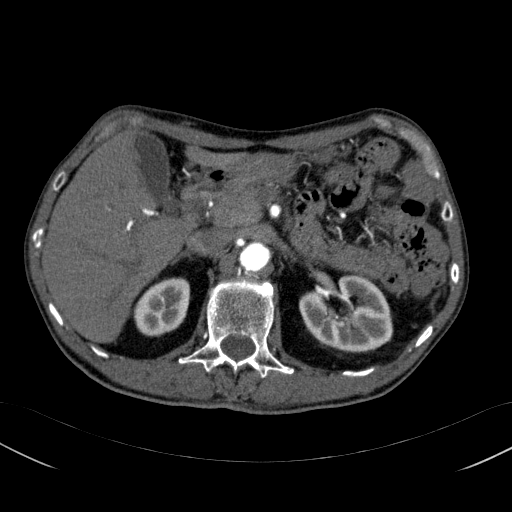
Picture 1: Arterial-phase CT, axial slice, soft-tissue window (W 450, L 110), mean of 3 thin slices.
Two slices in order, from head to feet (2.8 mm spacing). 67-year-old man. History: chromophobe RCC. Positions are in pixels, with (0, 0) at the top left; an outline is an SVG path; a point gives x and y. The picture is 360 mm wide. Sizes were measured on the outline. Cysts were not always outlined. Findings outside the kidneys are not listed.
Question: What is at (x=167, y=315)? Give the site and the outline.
Answer: Right kidney, 4.9 × 3.4 cm; outline M164 279H186L189 285V302L182 321L175 329L160 335L142 333L134 320V309L142 294Z.
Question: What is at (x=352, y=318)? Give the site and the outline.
Answer: Left kidney, 7.0 × 5.4 cm; outline M342 276L363 277L384 295L393 332L381 346L367 351H345L327 346L307 329L299 307L302 296L327 286L337 287L338 280Z.
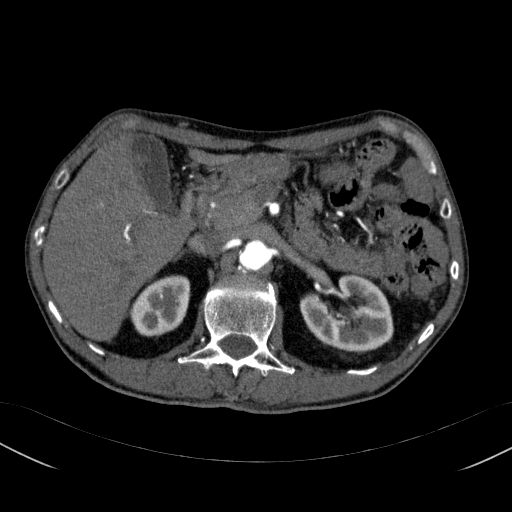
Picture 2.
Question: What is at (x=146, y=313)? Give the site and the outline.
Answer: Right kidney, 5.2 × 3.5 cm; outline M179 275L187 277L190 286L186 314L173 330L158 335L148 336L136 331L130 312L139 293L163 277Z.
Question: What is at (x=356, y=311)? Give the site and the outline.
Answer: Left kidney, 7.0 cm in long axis; outline M344 275L366 278L378 286L385 296L393 320V334L382 346L365 351H348L327 345L309 331L301 313V300L306 295L326 287H337L340 277Z.